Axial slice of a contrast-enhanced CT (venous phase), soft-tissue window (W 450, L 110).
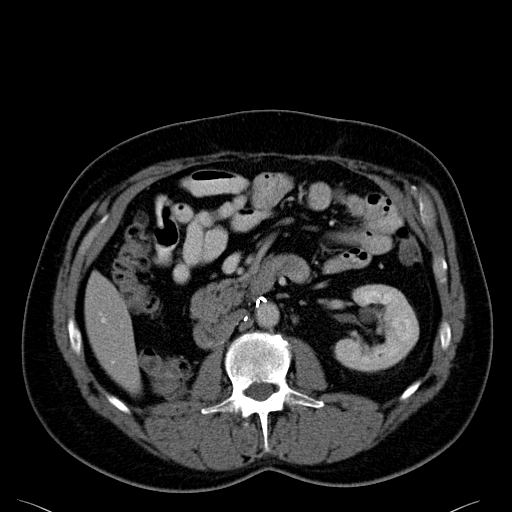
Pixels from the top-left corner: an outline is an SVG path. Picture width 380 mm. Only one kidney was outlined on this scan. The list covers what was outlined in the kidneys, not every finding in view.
FINDINGS: The picture shows the left kidney, 70 × 61 mm; outline M382 284L398 289L407 300L418 323L417 340L408 354L390 367L372 372L351 369L335 358L333 349L335 342L346 337L349 331L354 330L362 335L369 346L374 343H381L384 339L383 335L376 332L378 324L375 320L358 322L345 320V315L348 314L360 319L361 307L354 302L352 292L363 285Z.